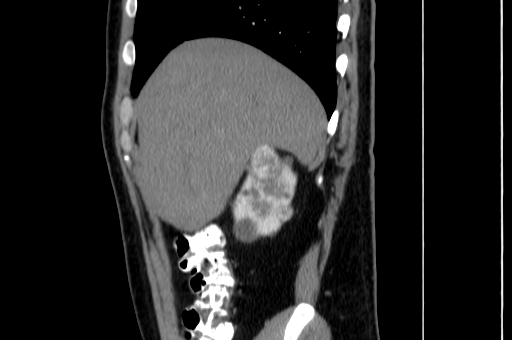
Contrast-enhanced CT (arterial phase), sagittal reformat, soft-tissue window.
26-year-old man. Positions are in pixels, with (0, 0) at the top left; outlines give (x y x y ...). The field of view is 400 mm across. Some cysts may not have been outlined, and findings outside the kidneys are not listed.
The picture shows a cyst in the right kidney, 20 mm in long axis; outline (241 219 249 219 254 222 256 229 255 239 251 241 242 241 236 238 233 229 233 226 236 222). Right kidney: outline (285 165 291 165 297 176 291 206 278 206 275 210 276 218 282 223 276 233 256 238 256 224 251 219 241 218 234 224 232 203 247 173 262 181 274 180). Mass in the upper pole of the right kidney: 37 mm in long axis; outline (263 143 271 146 281 157 287 156 292 157 292 164 285 165 281 173 274 179 262 181 256 179 248 172 252 151).
Pathology of the mass in the upper pole of the right kidney: clear cell renal cell carcinoma.